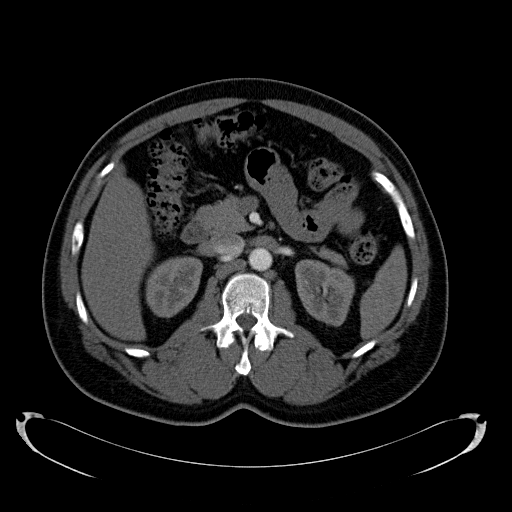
Picture 1: Axial slice of an arterial-phase CT, soft-tissue window.
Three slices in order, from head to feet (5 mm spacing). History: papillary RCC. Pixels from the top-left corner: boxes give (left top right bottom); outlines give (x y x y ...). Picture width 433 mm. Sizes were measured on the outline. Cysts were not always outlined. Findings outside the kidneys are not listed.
FINDINGS:
1. The picture shows the right kidney, 61 mm in long axis; outline (177 256 199 259 202 270 199 286 192 300 171 317 153 314 145 299 145 282 153 268).
2. The picture shows the left kidney, 65 × 48 mm; outline (306 259 317 260 340 268 353 278 354 293 341 325 328 325 311 316 305 309 296 287 294 270 296 263).
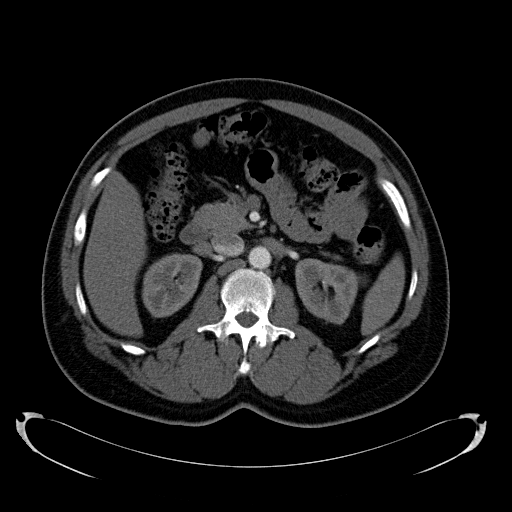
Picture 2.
FINDINGS:
1. The picture shows the right kidney, 64 × 45 mm; outline (177 253 197 256 202 267 198 285 191 298 170 315 153 317 142 298 145 271 164 255).
2. Left kidney: 64 × 52 mm; outline (313 258 324 263 345 266 356 273 356 296 348 316 343 323 336 324 317 317 303 304 297 291 294 273 295 266 300 260).
3. The picture shows the edge of the tumor in the middle part of the left kidney, 11 × 10 mm; box (356 275 366 285).
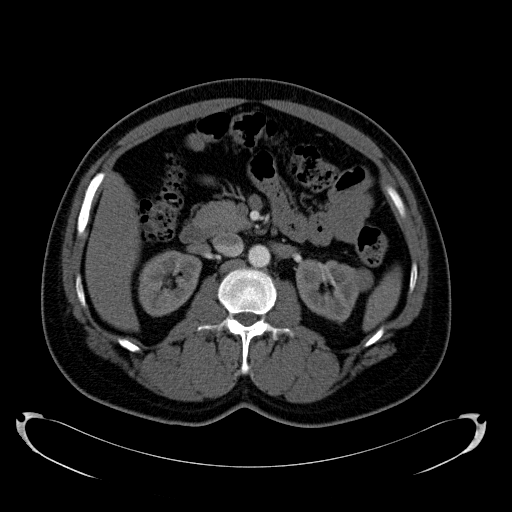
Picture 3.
FINDINGS:
1. Right kidney: 64 × 47 mm; outline (169 250 199 258 201 267 197 284 187 301 168 314 154 316 148 314 138 296 139 275 145 263 155 255).
2. Left kidney: 62 × 52 mm; outline (306 259 322 263 332 260 355 268 349 282 359 292 346 320 337 322 319 315 302 301 295 277 298 263).
3. A tumor in the middle part of the left kidney is seen (21 mm in long axis); outline (361 268 364 268 370 271 372 275 372 287 362 291 357 290 352 286 350 282 350 278 353 271).